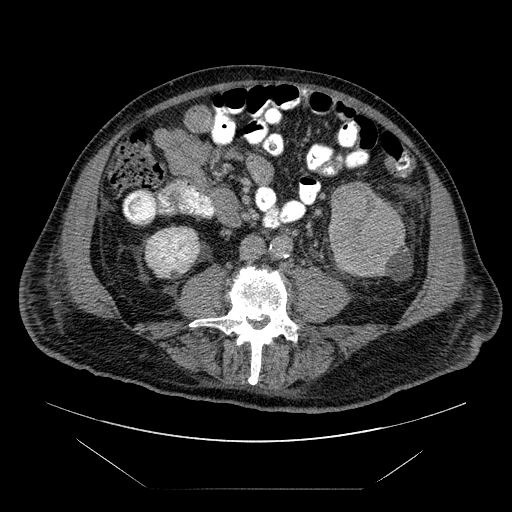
Picture 1: Contrast-enhanced CT, axial slice, soft-tissue window.
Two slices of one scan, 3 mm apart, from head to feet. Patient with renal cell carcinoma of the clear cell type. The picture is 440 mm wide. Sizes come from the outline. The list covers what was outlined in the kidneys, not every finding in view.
The picture shows the right kidney, 53 × 45 mm. Right renal cyst: 11 × 9 mm. The picture shows a cyst in the left kidney, 100 mm in long axis.
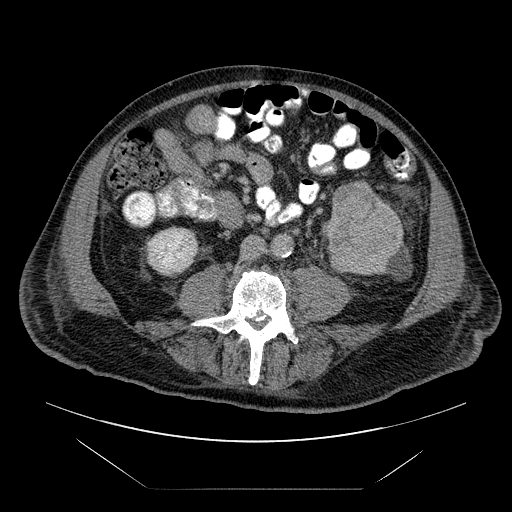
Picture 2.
The picture shows the right kidney, 48 × 41 mm. A right renal cyst is seen (7 mm in long axis). The picture shows a cyst in the left kidney, 99 mm in long axis.